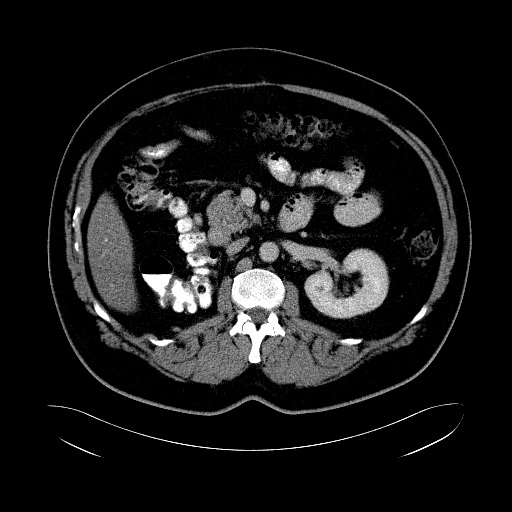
Venous-phase CT, axial slice, soft-tissue window (W 300, L 70).
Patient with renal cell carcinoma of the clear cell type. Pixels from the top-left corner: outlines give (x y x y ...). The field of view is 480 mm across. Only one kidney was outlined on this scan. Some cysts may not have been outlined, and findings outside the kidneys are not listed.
- Left kidney: 81 × 61 mm; outline (352 250 373 250 385 263 389 279 387 293 381 305 353 317 331 317 319 312 306 295 306 278 323 266 336 262 341 263)